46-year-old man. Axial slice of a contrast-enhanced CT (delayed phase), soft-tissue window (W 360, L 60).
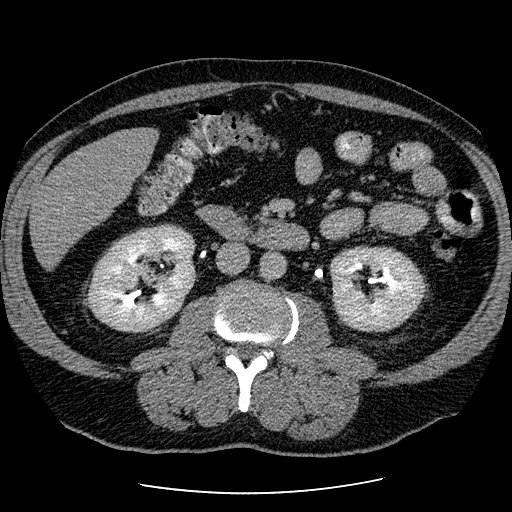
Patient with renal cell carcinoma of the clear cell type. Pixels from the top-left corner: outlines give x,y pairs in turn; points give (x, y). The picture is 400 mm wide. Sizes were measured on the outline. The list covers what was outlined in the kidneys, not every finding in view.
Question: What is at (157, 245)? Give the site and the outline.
Answer: Right kidney, 99 × 75 mm; outline (164,224,183,228,192,235,195,244,192,259,196,278,180,309,172,317,147,331,130,332,112,328,94,316,87,303,88,287,96,262,113,241,139,228).
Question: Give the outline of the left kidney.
Answer: Outline (366,246,392,248,407,255,418,267,425,285,418,307,406,321,386,331,365,331,342,323,333,306,329,272,331,260,337,253), 78 × 69 mm.